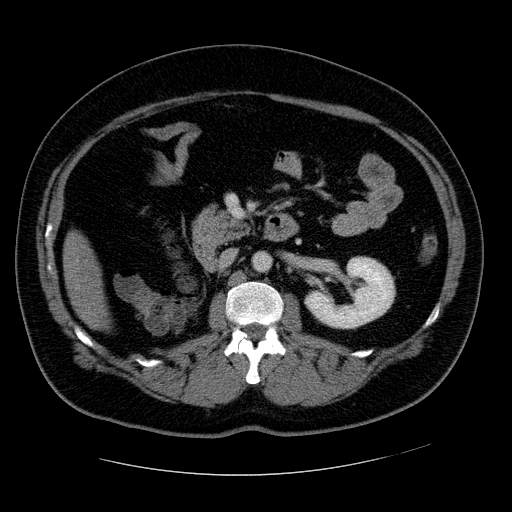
Picture 1: Axial slice of a contrast-enhanced CT, soft-tissue window (W 400, L 90).
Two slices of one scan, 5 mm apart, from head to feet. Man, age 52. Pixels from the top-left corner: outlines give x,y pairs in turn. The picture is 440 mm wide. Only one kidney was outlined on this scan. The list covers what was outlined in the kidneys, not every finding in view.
[{"finding": "left kidney", "details": "81 mm in long axis", "outline": "(364,256,386,266,394,278,394,301,379,318,353,329,340,329,322,324,314,318,304,303,306,293,319,280,339,269,345,271,347,261,350,258)"}]
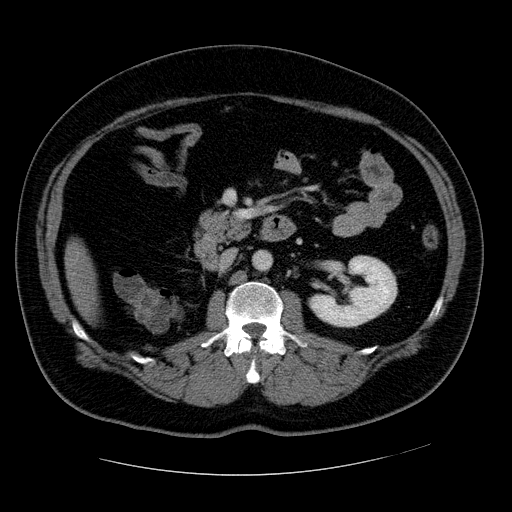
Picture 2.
[{"finding": "left kidney", "details": "80 × 56 mm", "outline": "(365,255,378,258,387,264,394,273,397,292,394,303,377,317,357,326,340,327,328,324,318,318,307,304,307,299,314,293,325,292,318,288,320,283,328,285,337,292,338,303,346,298,346,295,341,292,342,285,336,278,329,279,354,256)"}]